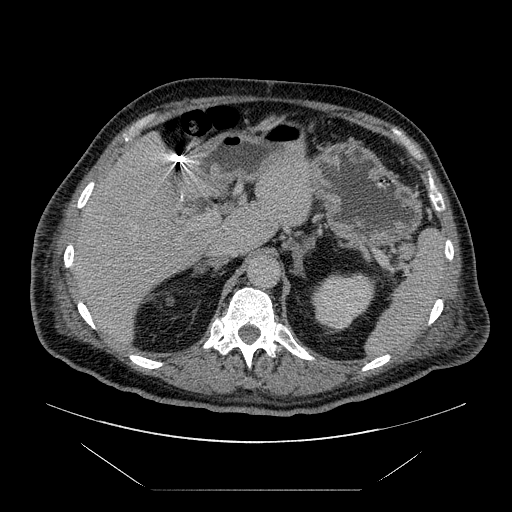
Picture 1: Contrast-enhanced CT, axial slice, soft-tissue window (W 360, L 60).
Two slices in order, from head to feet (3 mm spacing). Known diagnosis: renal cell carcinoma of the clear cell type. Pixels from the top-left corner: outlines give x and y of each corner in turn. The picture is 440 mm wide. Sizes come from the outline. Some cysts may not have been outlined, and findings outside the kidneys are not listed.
FINDINGS: Left kidney: 5.9 × 4.5 cm, averaging 100 HU; <outline>359 273 372 279 374 289 373 298 366 311 354 319 350 325 344 329 335 330 320 324 315 319 311 297 315 286 333 274 349 276</outline>.
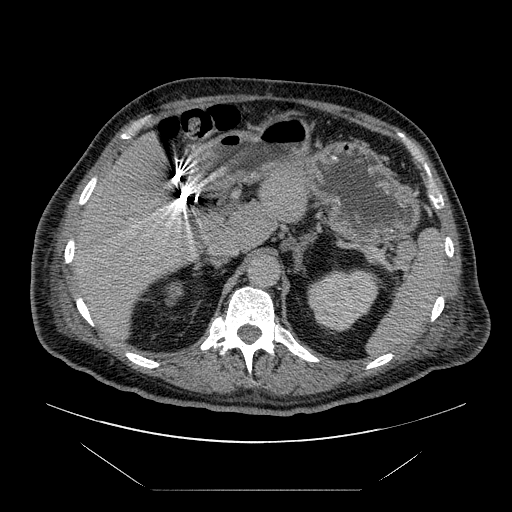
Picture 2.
FINDINGS:
1. Right kidney: 2.3 × 1.5 cm, averaging 35 HU; <outline>172 282 181 283 182 294 177 298 174 305 167 305 165 300 167 298 166 286</outline>.
2. Left kidney: 6.5 × 5.1 cm, about 100 HU; <outline>362 270 373 273 378 290 366 314 347 330 339 332 317 323 307 301 308 285 331 271</outline>.